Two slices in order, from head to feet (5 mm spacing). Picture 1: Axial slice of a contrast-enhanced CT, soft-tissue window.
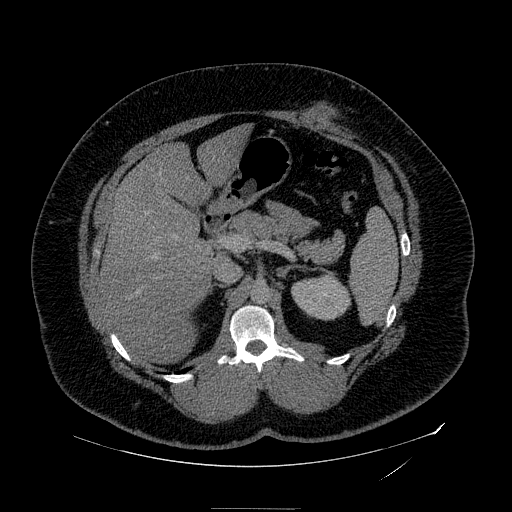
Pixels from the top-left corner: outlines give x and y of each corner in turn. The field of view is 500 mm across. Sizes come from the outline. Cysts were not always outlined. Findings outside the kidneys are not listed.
FINDINGS: The picture shows the left kidney, 6.2 × 4.8 cm; <outline>332 272 349 291 349 308 334 319 324 320 307 316 294 301 290 291 292 285 299 280</outline>.
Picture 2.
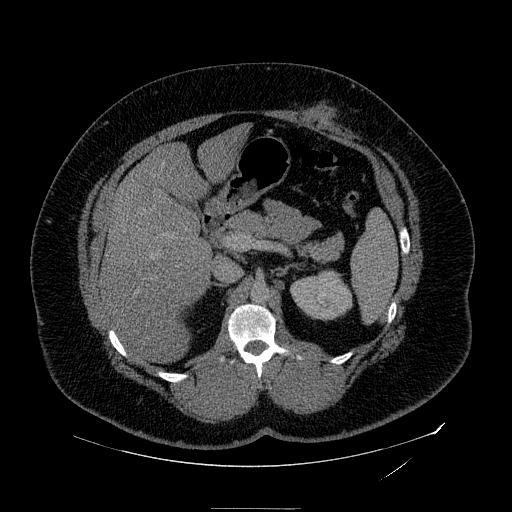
FINDINGS: Left kidney: 6.4 × 5.1 cm; <outline>322 270 334 270 349 287 352 306 335 319 313 319 293 300 290 293 291 284</outline>.